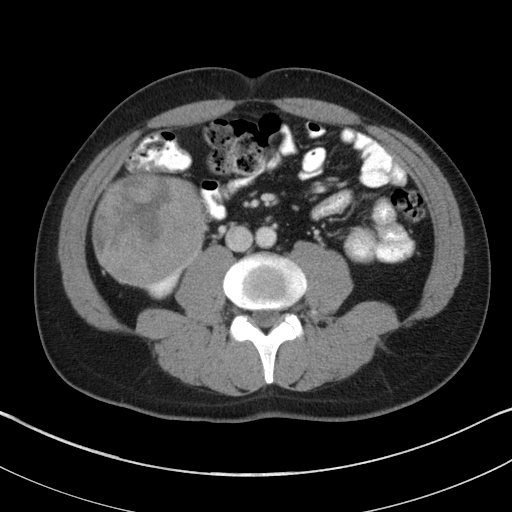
Axial slice of a contrast-enhanced CT (venous phase), soft-tissue window (W 400, L 50).
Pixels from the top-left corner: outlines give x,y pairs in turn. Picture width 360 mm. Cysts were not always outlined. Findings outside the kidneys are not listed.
[{"finding": "mass in the right kidney", "details": "87 × 78 mm, about 65 HU", "outline": "(135,175,156,175,186,180,192,184,201,200,206,218,201,249,185,268,154,285,143,288,118,282,100,265,93,243,94,216,103,193,112,183)"}, {"finding": "right kidney", "details": "mean 140 HU", "outline": "(182,270,175,287,165,297,159,299,151,297,145,289,159,284,166,278)"}]
Pathology of the mass in the right kidney: chromophobe renal cell carcinoma.